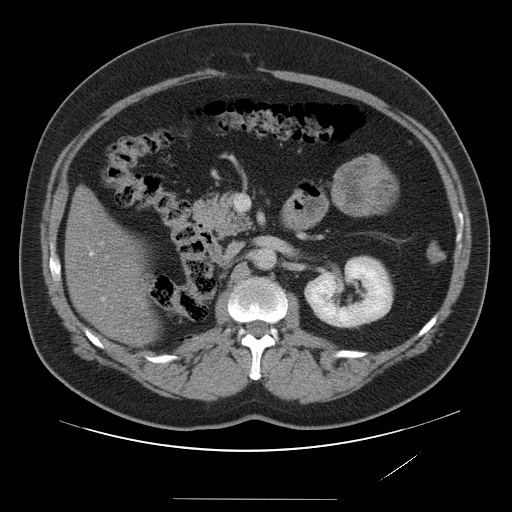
Picture 1: Axial slice of a contrast-enhanced CT, soft-tissue window.
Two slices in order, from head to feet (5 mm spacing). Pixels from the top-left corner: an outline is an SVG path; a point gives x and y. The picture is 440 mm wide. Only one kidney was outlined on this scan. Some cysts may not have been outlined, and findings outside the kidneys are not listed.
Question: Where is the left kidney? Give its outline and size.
Answer: Outline M365 255L379 259L387 270L394 289L392 304L387 314L356 327H340L326 323L314 314L304 293L308 281L324 269L330 271L333 266H338L343 274L349 258Z, 78 mm in long axis.
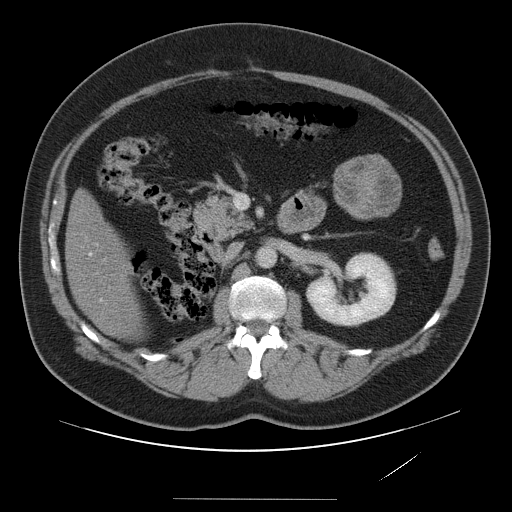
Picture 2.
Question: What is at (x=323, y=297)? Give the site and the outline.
Answer: Left kidney, 79 × 58 mm; outline M370 252L379 255L393 271L396 284L394 302L388 311L358 325H335L319 318L306 298L307 285L322 271L336 264L343 269L347 260L355 254Z.